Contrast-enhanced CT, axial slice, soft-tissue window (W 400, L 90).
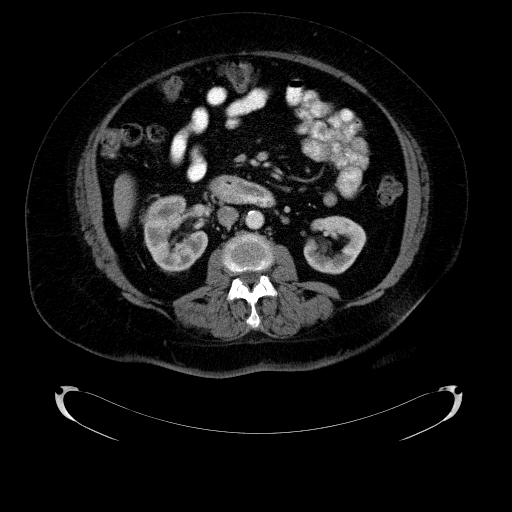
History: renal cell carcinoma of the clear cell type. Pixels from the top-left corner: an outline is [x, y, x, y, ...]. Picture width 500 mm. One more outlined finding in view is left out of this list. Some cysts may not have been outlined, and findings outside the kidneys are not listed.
The picture shows the right kidney, 7.6 cm in long axis, mean 110 HU; outline [170, 195, 183, 196, 187, 207, 196, 217, 185, 220, 177, 230, 172, 231, 169, 240, 177, 236, 177, 241, 180, 241, 183, 237, 180, 232, 191, 230, 189, 224, 196, 221, 207, 237, 203, 253, 187, 269, 180, 271, 161, 269, 154, 261, 144, 240, 144, 214, 151, 203, 159, 197]. The left kidney is seen (6.4 × 5.7 cm); outline [345, 217, 362, 227, 365, 233, 365, 243, 350, 266, 341, 273, 326, 273, 310, 266, 304, 256, 303, 248, 310, 237, 316, 239, 320, 246, 326, 247, 326, 254, 330, 256, 339, 253, 348, 240, 342, 235, 336, 238, 324, 235, 320, 230, 311, 230, 310, 225, 319, 218].